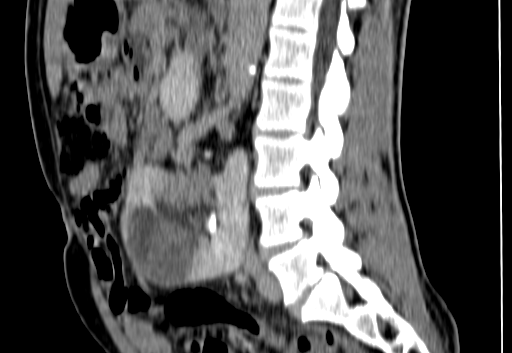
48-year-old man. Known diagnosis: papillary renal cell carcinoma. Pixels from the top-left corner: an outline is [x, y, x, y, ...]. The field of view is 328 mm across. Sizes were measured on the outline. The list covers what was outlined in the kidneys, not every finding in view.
FINDINGS:
1. The edge of the left renal mass (part 1 of 2) is seen (86 mm in long axis); outline [198, 161, 205, 162, 215, 173, 213, 182, 215, 187, 213, 200, 206, 207, 204, 215, 199, 215, 193, 212, 189, 213, 190, 220, 200, 233, 199, 254, 191, 274, 191, 283, 170, 289, 151, 285, 133, 271, 119, 229, 120, 213, 130, 175, 145, 166, 174, 170, 182, 166, 187, 169, 196, 165].
2. The picture shows the edge of the left renal mass (part 2 of 2), 26 mm in long axis; outline [190, 17, 204, 23, 207, 33, 206, 43, 204, 48, 197, 51, 195, 57, 177, 53, 176, 39, 174, 36, 179, 30, 180, 26].
3. The left kidney (part 1 of 2) is seen (45 × 28 mm); outline [184, 54, 197, 58, 203, 71, 201, 98, 196, 112, 182, 122, 173, 122, 164, 117, 160, 109, 158, 85, 171, 57].
4. The picture shows the left kidney (part 2 of 2), 92 × 40 mm, mean 120 HU; outline [240, 148, 246, 153, 248, 166, 246, 191, 249, 233, 244, 259, 235, 271, 212, 280, 192, 283, 191, 279, 200, 253, 201, 233, 190, 220, 190, 216, 203, 216, 215, 196, 214, 176, 223, 168, 228, 154].
Delayed-phase CT, sagittal reformat, soft-tissue window (W 300, L 70).